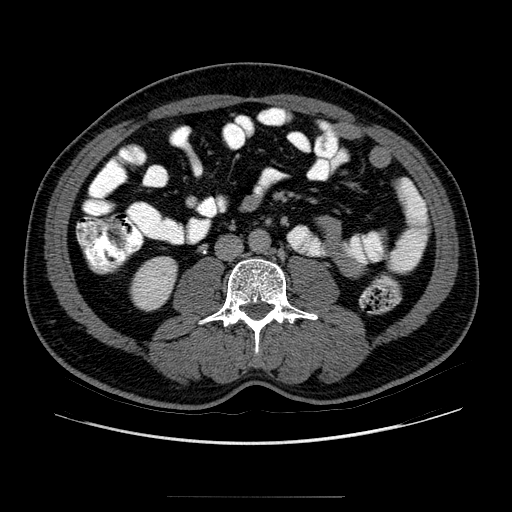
Picture 1: Contrast-enhanced CT (delayed phase), axial slice, soft-tissue window (W 450, L 110), mean of 5 thin slices.
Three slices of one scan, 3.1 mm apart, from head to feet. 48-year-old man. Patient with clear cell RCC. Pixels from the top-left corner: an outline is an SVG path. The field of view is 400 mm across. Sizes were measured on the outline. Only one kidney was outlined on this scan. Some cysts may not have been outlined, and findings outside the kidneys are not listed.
FINDINGS: The picture shows the right kidney, 48 mm in long axis, mean 180 HU; outline M157 256L171 257L177 264V274L168 299L154 310L145 311L137 308L133 304L129 291L133 276L138 268L147 260Z.
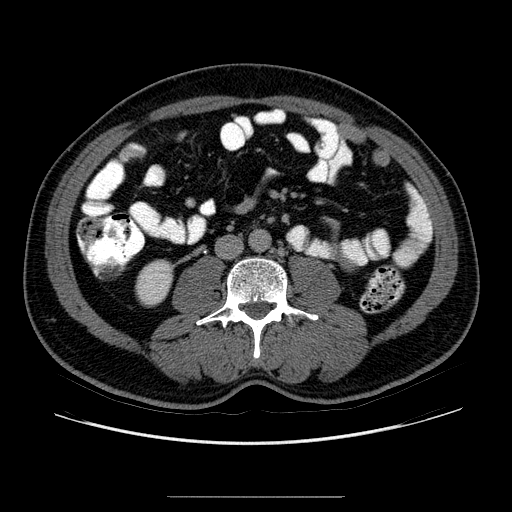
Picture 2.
FINDINGS: The right kidney is seen (39 mm in long axis, mean 185 HU); outline M156 260L167 261L173 268L172 279L166 295L154 305L144 304L138 299L135 290L139 273L145 266Z.
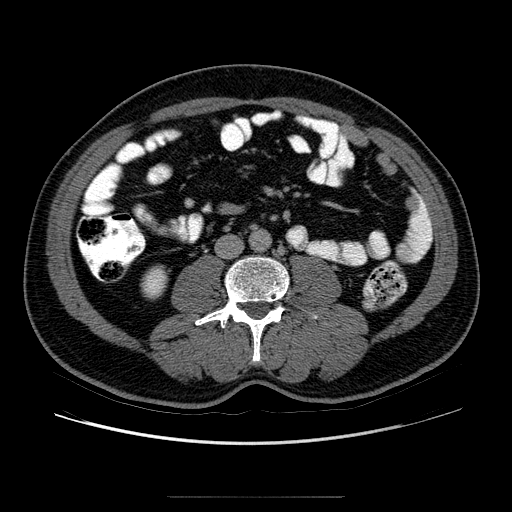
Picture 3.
FINDINGS: The picture shows the right kidney, 27 × 19 mm, about 170 HU; outline M161 266L167 277L165 286L157 298L146 297L142 291V278L152 267Z.